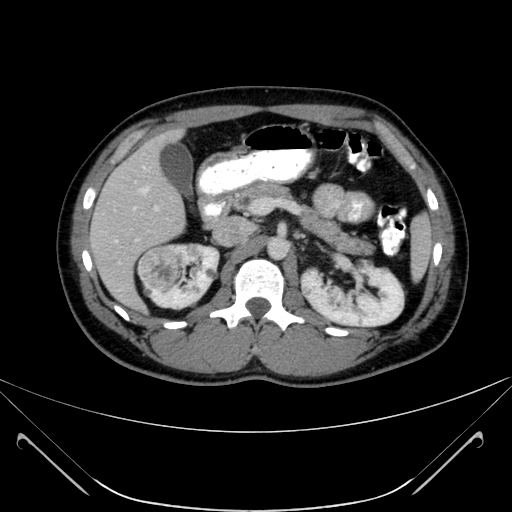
Picture 1: Contrast-enhanced CT (venous phase), axial slice, soft-tissue window (W 360, L 60).
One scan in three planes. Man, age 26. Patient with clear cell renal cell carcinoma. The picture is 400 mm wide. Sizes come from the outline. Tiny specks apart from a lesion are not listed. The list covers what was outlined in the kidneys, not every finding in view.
FINDINGS:
1. The picture shows a mass in the upper pole of the right kidney, 4.2 × 3.4 cm, mean 100 HU.
2. The right kidney is seen.
3. The picture shows the left kidney, 8.4 × 5.5 cm.
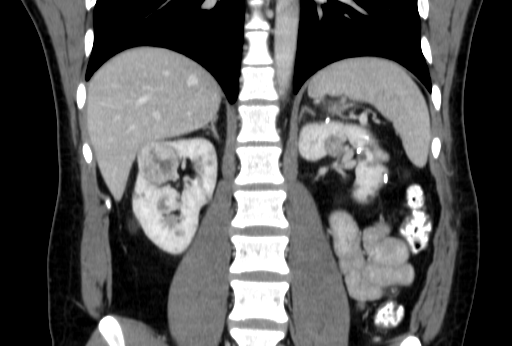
Picture 2: Coronal reformat of a contrast-enhanced CT (venous phase), soft-tissue window (W 360, L 60).
FINDINGS:
1. Mass in the upper pole of the right kidney: 3.7 × 3.4 cm, about 105 HU.
2. Right kidney.
3. The left kidney is seen (averaging 145 HU).
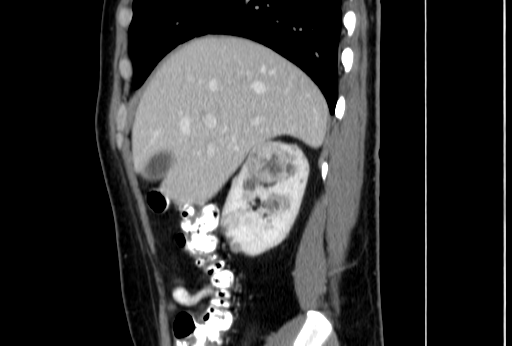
Picture 3: Sagittal reformat of a venous-phase CT, soft-tissue window (W 360, L 60).
FINDINGS:
1. The picture shows the right kidney.
2. Mass in the upper pole of the right kidney: 4.5 cm in long axis, about 90 HU.
In three dimensions the mass in the upper pole of the right kidney is 4.4 × 3.4 cm across and 4.0 cm from top to bottom, with a volume near 23 mL.